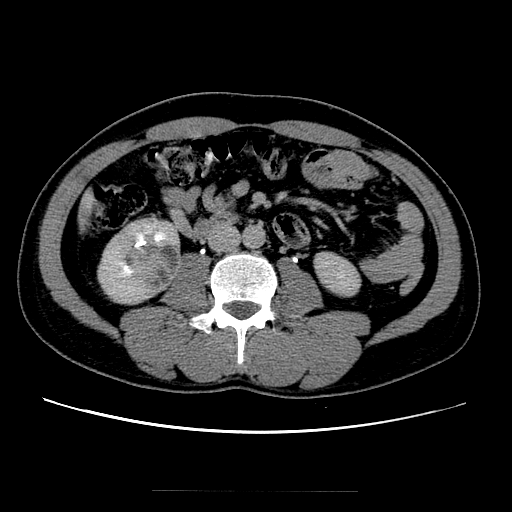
Picture 1: Contrast-enhanced CT (delayed phase), axial slice, soft-tissue window (W 300, L 70).
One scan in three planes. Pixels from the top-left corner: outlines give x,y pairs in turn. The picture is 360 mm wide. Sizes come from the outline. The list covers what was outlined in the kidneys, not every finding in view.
FINDINGS:
1. Right kidney: outline (153,216,170,221,177,231,179,257,175,247,168,243,147,243,133,250,128,256,130,273,136,282,150,291,165,289,136,304,122,304,109,300,97,278,97,268,104,247,119,229,136,219).
2. A right renal mass is seen (37 × 35 mm); outline (147,244,169,244,175,247,178,257,178,268,172,282,166,287,155,291,142,287,132,276,130,253).
3. The picture shows the left kidney, 39 × 26 mm; outline (332,252,352,263,361,279,361,285,354,295,340,297,320,284,314,267,316,253).
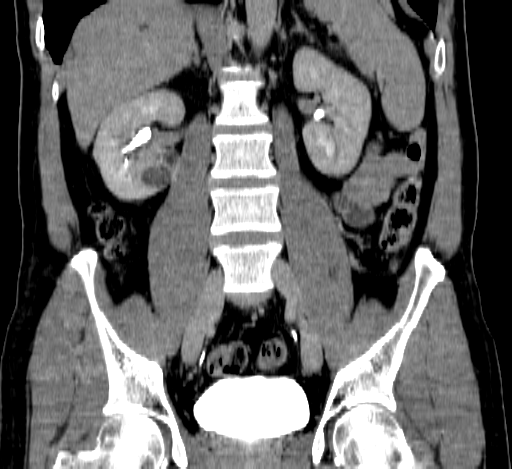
Picture 2: Coronal reformat of a delayed-phase CT, soft-tissue window.
FINDINGS:
1. The picture shows the right kidney, outline (151,89,171,89,182,99,185,112,178,126,171,132,169,147,163,148,159,145,149,145,134,153,129,164,129,173,133,180,145,188,156,189,156,193,138,202,122,201,104,183,94,159,94,143,99,125,110,110,126,100,134,99).
2. Right renal mass: 37 mm in long axis; outline (150,146,173,149,179,156,177,170,172,181,159,191,154,188,145,187,133,180,130,172,130,163,134,153).
3. The left kidney is seen (96 × 50 mm); outline (303,46,313,47,358,79,369,93,370,115,361,151,352,169,340,177,330,177,320,173,311,162,304,145,304,125,308,121,317,119,320,105,313,93,300,91,293,81,293,57).
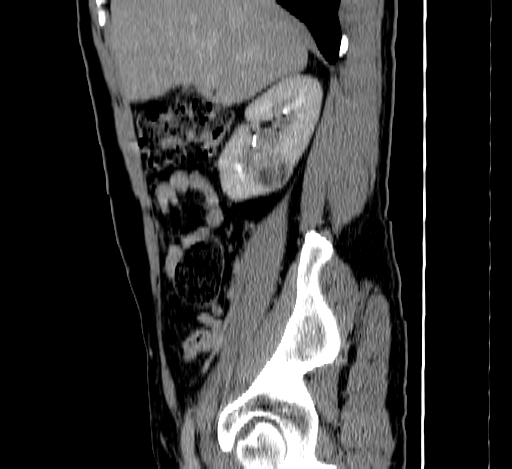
Picture 3: Contrast-enhanced CT (delayed phase), sagittal reformat, soft-tissue window.
FINDINGS:
1. A right renal mass is seen (35 × 29 mm); outline (261,146,271,146,285,153,291,164,288,180,274,191,254,183,243,170,246,153).
2. The picture shows the right kidney, outline (309,75,318,79,322,90,320,113,307,148,292,172,286,153,270,145,253,148,246,154,242,170,254,183,268,189,269,193,241,202,231,201,221,187,218,161,225,142,243,119,245,107,282,78).
Whole right renal mass: 37 × 34 mm across and 32 mm from top to bottom; volume about 19 mL. Pathologic stage pT1a, which fits its size.
IMPRESSION: The right renal mass proved to be clear cell renal cell carcinoma.